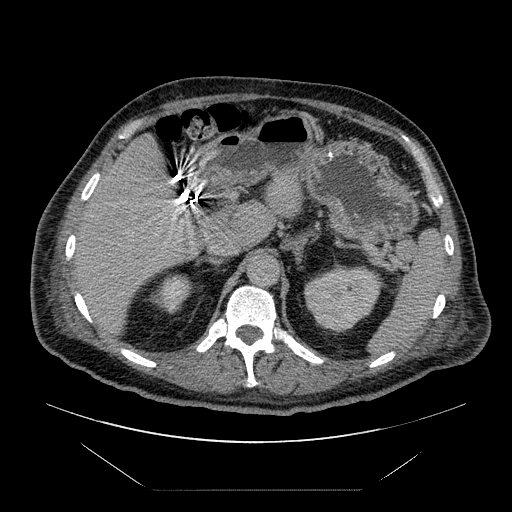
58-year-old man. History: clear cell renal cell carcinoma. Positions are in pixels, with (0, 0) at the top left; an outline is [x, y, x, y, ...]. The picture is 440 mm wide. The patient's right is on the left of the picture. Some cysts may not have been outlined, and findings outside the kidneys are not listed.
FINDINGS:
1. The picture shows the right kidney, 39 × 31 mm; outline [176, 274, 185, 276, 188, 278, 192, 287, 188, 297, 182, 302, 179, 310, 170, 313, 150, 300, 151, 294, 155, 291, 164, 278].
2. The picture shows the left kidney, 69 mm in long axis; outline [362, 266, 379, 274, 380, 292, 373, 309, 346, 331, 336, 332, 317, 325, 306, 306, 305, 285, 322, 272, 338, 267].
Axial slice of a contrast-enhanced CT, soft-tissue window.